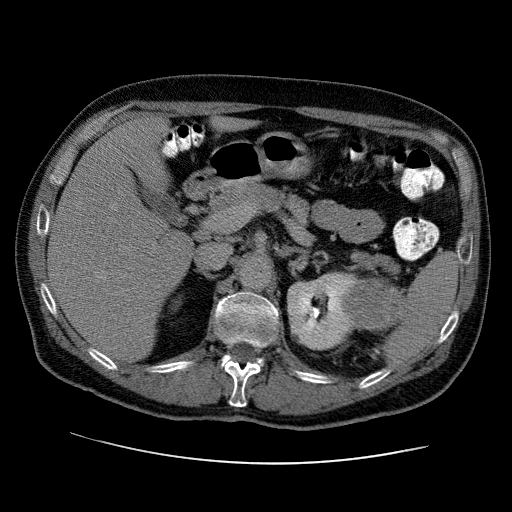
Picture 1: Delayed-phase CT, axial slice, soft-tissue window (W 450, L 110).
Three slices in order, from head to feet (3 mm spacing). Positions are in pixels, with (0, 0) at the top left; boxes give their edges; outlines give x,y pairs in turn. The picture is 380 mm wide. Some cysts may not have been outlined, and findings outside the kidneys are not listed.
- Right kidney: 9 × 5 mm; box (left=172, top=299, right=180, bottom=309)
- Left kidney: 67 mm in long axis, averaging 160 HU; outline (331,271,354,273,357,278,340,297,341,311,353,329,348,337,338,346,325,350,312,350,297,343,299,335,290,331,286,308,288,287,298,280,312,280)
- Edge of the tumor in the left kidney: 48 × 41 mm; outline (358,278,385,278,403,294,402,315,385,331,354,328,342,311,341,296)
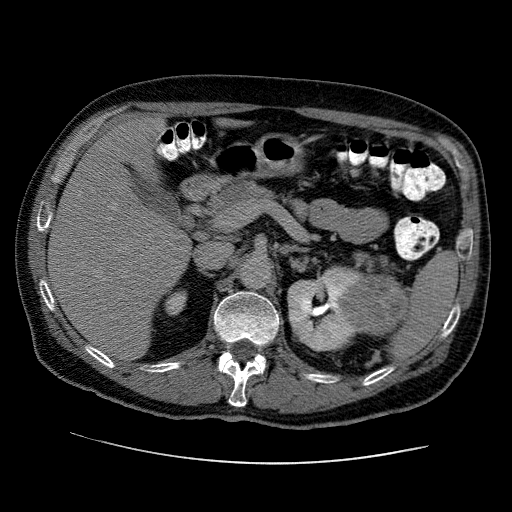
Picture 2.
- Right kidney: 21 × 14 mm, mean 130 HU; outline (184,291,186,293,186,299,182,311,173,315,169,314,165,308,166,300,174,292)
- Left kidney: 69 × 61 mm; outline (335,265,359,271,360,274,344,288,337,300,342,318,356,332,354,338,343,348,330,351,314,351,299,342,298,335,292,331,288,318,288,287,301,279,315,278)
- Outer part of the tumor in the left kidney: 53 × 48 mm; outline (361,273,384,273,394,277,407,296,408,305,404,318,395,330,383,337,357,332,340,313,340,295)
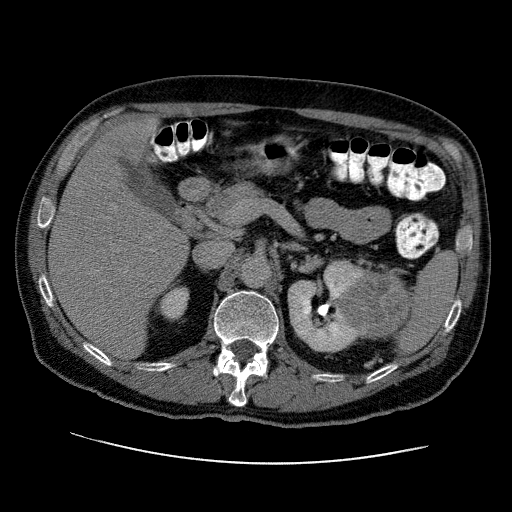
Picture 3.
- Right kidney: 28 × 20 mm, about 145 HU; outline (181,286,186,287,188,289,189,296,183,314,179,319,173,320,165,318,159,311,159,305,161,299,165,293,175,287)
- Left kidney: about 160 HU; outline (333,260,348,260,364,270,342,290,335,307,342,321,358,338,340,351,314,351,297,338,290,323,288,289,298,280,321,277,325,266)
- Outer part of the tumor in the left kidney: 57 × 52 mm; outline (365,270,396,271,409,292,408,315,403,325,387,339,373,340,358,338,355,331,342,321,336,307,336,300,342,290)